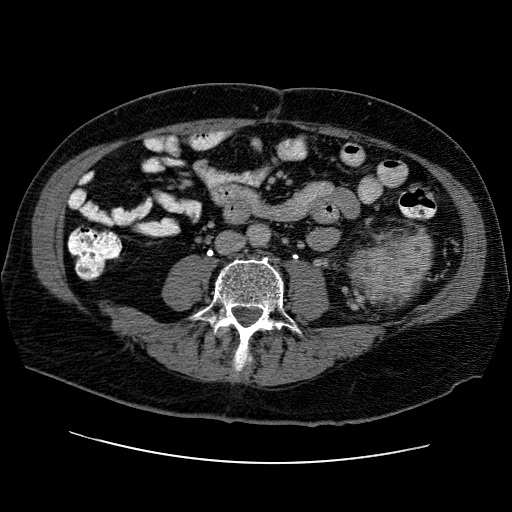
Picture 1: Axial slice of a contrast-enhanced CT (delayed phase), soft-tissue window (W 450, L 110).
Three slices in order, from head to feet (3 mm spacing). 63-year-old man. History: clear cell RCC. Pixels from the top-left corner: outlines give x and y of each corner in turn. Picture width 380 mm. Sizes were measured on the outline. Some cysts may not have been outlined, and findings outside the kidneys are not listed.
FINDINGS: Left renal mass: 69 × 56 mm; <outline>415 225 422 226 433 240 433 262 418 293 393 309 386 303 371 303 352 284 347 270 351 255 356 250 374 246 373 236 381 231 399 233 402 229 411 231</outline>.
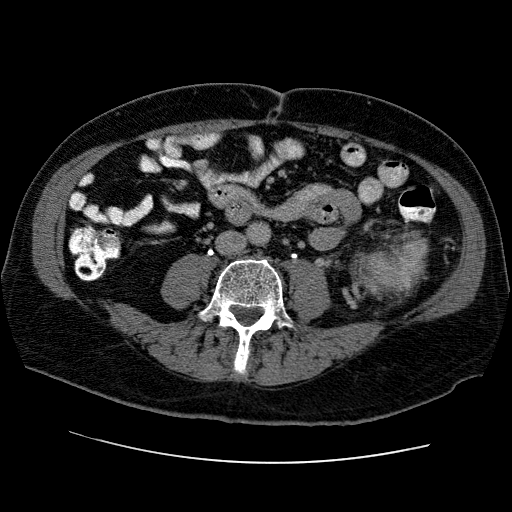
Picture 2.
FINDINGS: The outer part of the left renal mass is seen (63 × 40 mm); <outline>417 231 427 238 426 265 409 294 403 296 398 292 390 292 378 298 354 281 350 267 357 252 368 254 377 250 387 250</outline>.
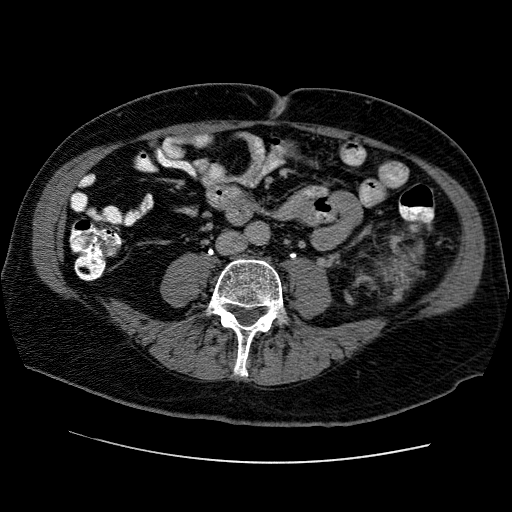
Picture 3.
FINDINGS:
1. Edge of the left renal mass (part 1 of 2): 18 mm in long axis; <outline>359 270 362 270 374 278 376 285 375 288 369 288 366 282 357 276</outline>.
2. The edge of the left renal mass (part 2 of 2) is seen (43 × 30 mm); <outline>416 240 421 240 423 253 415 264 414 279 407 288 395 286 375 275 375 260 381 256 387 258 413 246</outline>.